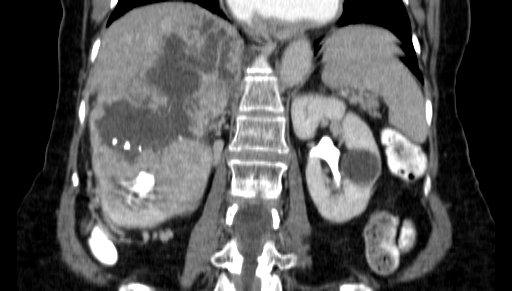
Coronal reformat of a delayed-phase CT, soft-tissue window (W 400, L 90).
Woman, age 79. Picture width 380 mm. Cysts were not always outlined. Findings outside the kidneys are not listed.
The picture shows the right kidney, 58 × 35 mm, averaging 160 HU. Tumor in the right kidney: 159 × 103 mm, about 85 HU. Left kidney. A cyst in the left kidney is seen (32 mm in long axis, about 25 HU).
The tumor in the right kidney proved to be clear cell RCC.